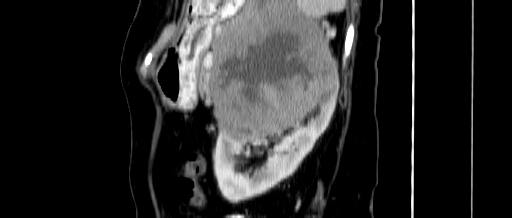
Contrast-enhanced CT, sagittal reformat, soft-tissue window (W 300, L 70).
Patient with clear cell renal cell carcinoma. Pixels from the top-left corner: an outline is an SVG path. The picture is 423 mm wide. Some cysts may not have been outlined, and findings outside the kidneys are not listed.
[{"finding": "region outlined for the mass in the left kidney", "outline": "M263 3H287L296 6L305 14L317 18L329 40L331 54L337 61L339 86L337 93L329 102L317 106L294 126L278 135H268L243 144L238 141H227L218 134L212 101L202 90L203 70L212 65L215 36L233 18L239 17L245 9Z"}, {"finding": "left kidney", "outline": "M336 97L335 108L327 129L289 177L283 179L263 193L240 202H230L222 196L213 171V148L217 137L242 145L268 136H278L295 126L317 106Z"}]